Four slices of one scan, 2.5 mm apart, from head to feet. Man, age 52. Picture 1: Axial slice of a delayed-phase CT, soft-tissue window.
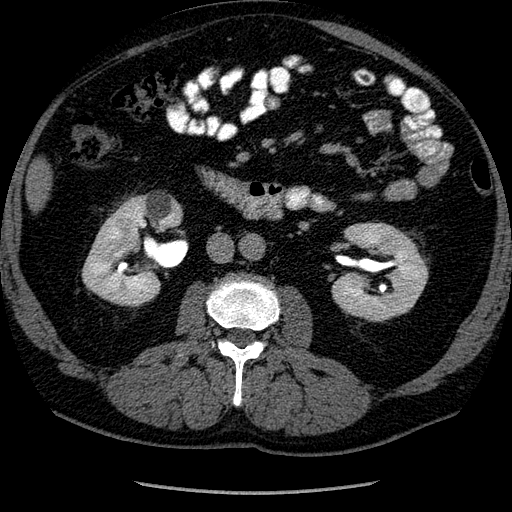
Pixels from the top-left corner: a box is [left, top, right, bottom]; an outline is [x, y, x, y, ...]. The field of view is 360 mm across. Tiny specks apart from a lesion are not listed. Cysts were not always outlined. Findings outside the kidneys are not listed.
FINDINGS:
1. The right kidney is seen (90 × 61 mm); outline [147, 193, 146, 212, 150, 219, 158, 221, 171, 213, 171, 195, 182, 210, 178, 234, 167, 230, 157, 233, 150, 225, 146, 227, 149, 234, 159, 242, 175, 240, 168, 245, 161, 255, 169, 268, 166, 276, 163, 270, 156, 271, 161, 284, 156, 298, 132, 307, 111, 303, 87, 290, 82, 281, 81, 270, 100, 226, 128, 196].
2. A right renal cyst is seen (22 × 20 mm); outline [160, 190, 170, 195, 171, 210, 165, 218, 156, 220, 150, 219, 147, 215, 145, 203, 148, 192].
3. The left kidney is seen (74 × 70 mm); outline [356, 223, 384, 223, 399, 229, 412, 239, 425, 259, 428, 268, 427, 283, 406, 313, 383, 321, 369, 321, 344, 313, 334, 301, 331, 290, 334, 280, 341, 272, 349, 269, 337, 262, 339, 256, 360, 258, 369, 255, 355, 244, 348, 249, 342, 249, 346, 241, 343, 230].
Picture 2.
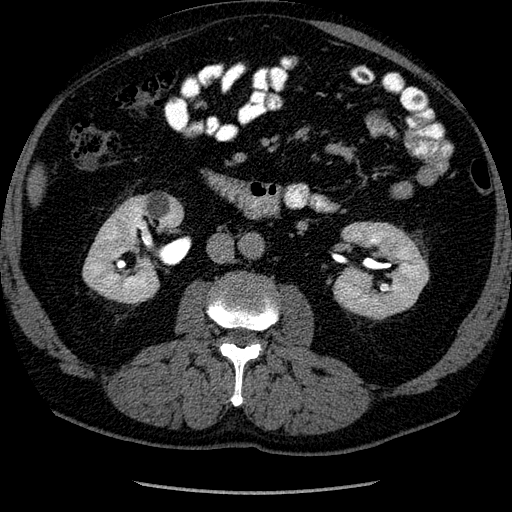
FINDINGS:
1. The right kidney is seen; outline [164, 192, 175, 197, 183, 211, 178, 233, 168, 234, 163, 232, 158, 234, 155, 227, 148, 225, 157, 244, 174, 240, 163, 253, 166, 265, 158, 261, 167, 271, 156, 269, 160, 285, 153, 298, 137, 305, 120, 303, 102, 297, 87, 287, 81, 273, 84, 259, 99, 228, 115, 207, 129, 196, 148, 193, 145, 210, 157, 225, 157, 220, 171, 210, 170, 199].
2. A right renal cyst is seen (21 × 18 mm); outline [154, 191, 163, 192, 169, 199, 170, 207, 169, 212, 163, 217, 157, 219, 150, 218, 146, 209, 147, 197, 149, 193].
3. The picture shows the left kidney, 74 × 69 mm; outline [355, 222, 382, 222, 401, 229, 427, 260, 429, 278, 412, 307, 375, 320, 351, 313, 334, 299, 333, 285, 338, 272, 345, 266, 337, 261, 339, 254, 358, 264, 375, 250, 356, 244, 350, 252, 340, 252, 342, 229].
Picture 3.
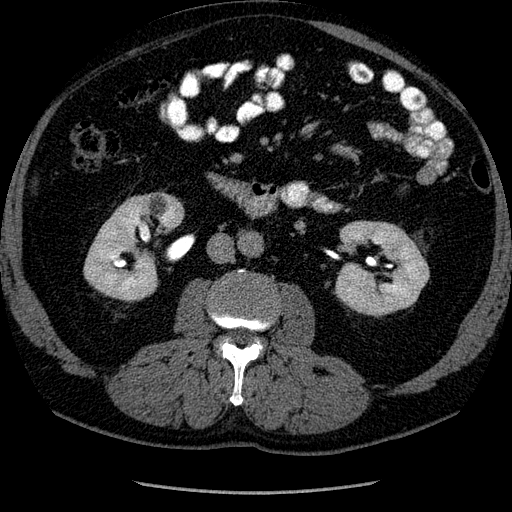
FINDINGS:
1. The picture shows the right kidney (part 1 of 2), outline [151, 192, 163, 192, 177, 197, 183, 209, 183, 218, 180, 224, 170, 233, 153, 236, 154, 240, 160, 239, 161, 245, 159, 249, 154, 250, 158, 261, 156, 270, 159, 283, 154, 293, 140, 301, 129, 303, 106, 297, 88, 285, 82, 271, 88, 248, 101, 224, 117, 206, 130, 196].
2. The right kidney (part 2 of 2) is seen; outline [173, 242, 168, 248, 164, 256, 162, 256, 162, 253, 166, 246].
3. The picture shows a right renal cyst, 17 × 14 mm; outline [158, 193, 164, 198, 166, 203, 166, 209, 161, 215, 156, 217, 149, 214, 147, 206, 150, 195].
4. The left kidney is seen (74 × 67 mm); outline [355, 221, 386, 222, 402, 229, 415, 242, 428, 264, 429, 277, 412, 306, 382, 317, 357, 313, 337, 300, 334, 288, 343, 260, 364, 266, 365, 257, 377, 253, 380, 249, 379, 246, 371, 243, 368, 246, 357, 245, 356, 253, 352, 255, 339, 252, 341, 227].
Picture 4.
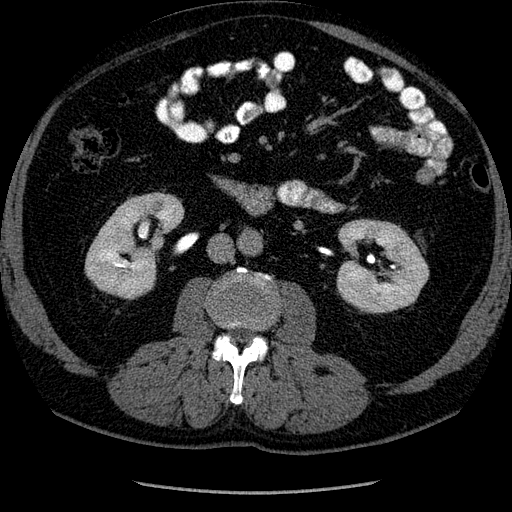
FINDINGS:
1. Right kidney: 86 × 56 mm; outline [153, 192, 171, 194, 179, 198, 183, 217, 178, 226, 165, 236, 158, 252, 153, 289, 129, 300, 103, 292, 93, 285, 84, 273, 85, 256, 99, 228, 115, 208, 130, 196].
2. The outer part of the right renal cyst is seen (9 × 6 mm); box [152, 202, 162, 211].
3. The picture shows the left kidney, 74 × 65 mm; outline [370, 219, 393, 223, 405, 230, 429, 269, 427, 281, 414, 303, 386, 313, 374, 314, 360, 311, 341, 299, 337, 291, 337, 273, 340, 263, 350, 257, 348, 253, 342, 250, 338, 238, 338, 231, 343, 224].